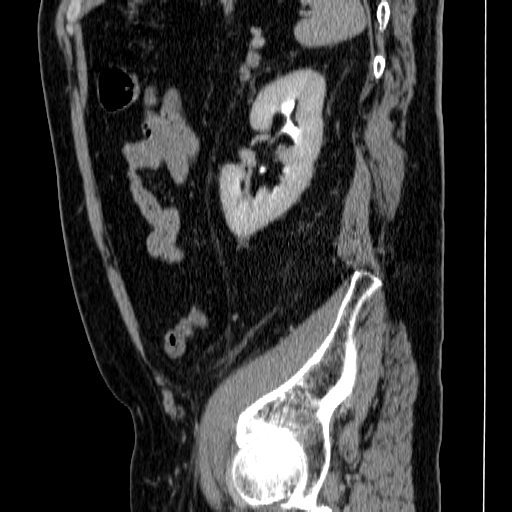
Contrast-enhanced CT (delayed phase), sagittal reformat, soft-tissue window.
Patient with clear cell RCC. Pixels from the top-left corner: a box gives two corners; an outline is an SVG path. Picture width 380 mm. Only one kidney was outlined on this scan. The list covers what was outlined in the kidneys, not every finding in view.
Left kidney (part 1 of 2): 8 mm in long axis; box x1=259 y1=165 x2=267 y2=174. The picture shows the left kidney (part 2 of 2), outline M309 67L321 73L325 85L321 111L322 142L310 180L299 198L281 217L248 239H240L230 231L224 217L219 195L220 170L229 162L236 163L240 153L250 148L255 152L256 160L250 179L251 193H255L261 186L270 188L277 185L283 164L274 160V152L280 143L290 146L292 140L288 134H280L272 142L266 140L251 144L258 133L251 126L250 110L261 89L270 81L293 70Z.